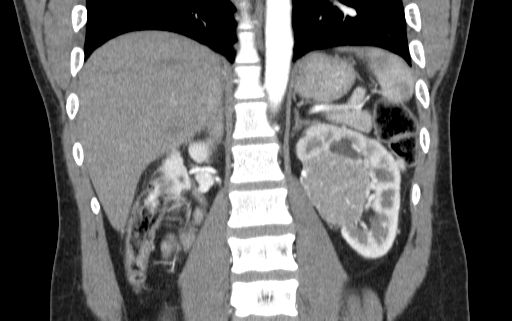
Coronal reformat of an arterial-phase CT, soft-tissue window (W 400, L 40).
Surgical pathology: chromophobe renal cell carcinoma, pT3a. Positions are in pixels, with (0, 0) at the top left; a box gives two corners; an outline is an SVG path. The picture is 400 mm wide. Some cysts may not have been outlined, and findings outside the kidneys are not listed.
- Right kidney (part 1 of 2): about 155 HU; outline M173 150L180 153L188 180V187L180 191L181 204L176 207H173L171 183L166 181L159 169L162 161Z
- Right kidney (part 2 of 2): 20 mm in long axis; outline M200 141L207 143L211 151L209 161L200 163L191 159L188 148L192 142Z
- Cyst in the right kidney: 5 × 4 mm; box x1=181 y1=189 x2=186 y2=193
- Mass in the left kidney: 61 × 53 mm, mean 90 HU; outline M325 151L351 157L363 165L369 177L367 195L361 215L353 222L337 228L329 227L312 205L301 182L303 166L306 162Z
- Left kidney: outline M327 123L355 130L381 142L395 157L400 171L398 230L393 245L383 256L368 259L349 247L340 229L341 226L357 220L362 214L370 182L367 169L347 156L352 150L344 137L335 142L332 151L325 150L311 157L303 165L297 156L296 146L304 130L310 125Z